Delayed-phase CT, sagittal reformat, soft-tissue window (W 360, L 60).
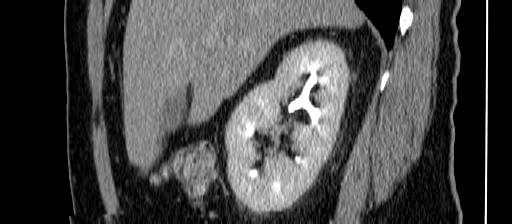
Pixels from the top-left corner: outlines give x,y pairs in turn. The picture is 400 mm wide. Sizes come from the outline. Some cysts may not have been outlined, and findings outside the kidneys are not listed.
The right kidney is seen (14.9 cm in long axis); outline (309,38,314,41,318,38,327,38,342,49,349,71,344,111,334,146,311,187,291,207,269,213,252,213,237,201,229,185,225,142,228,119,237,103,253,87,272,79,283,55).